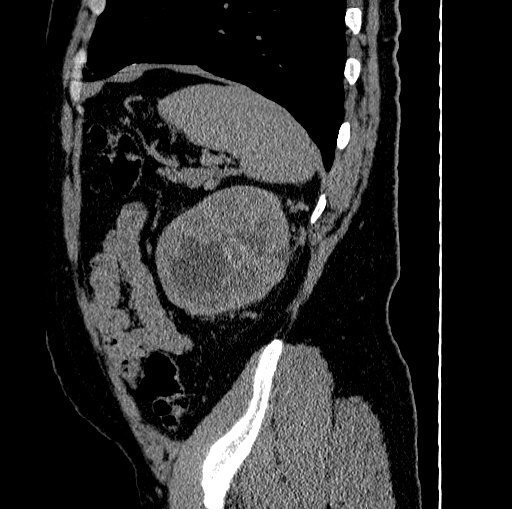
Sagittal reformat of a contrast-enhanced CT (delayed phase), soft-tissue window (W 300, L 70).
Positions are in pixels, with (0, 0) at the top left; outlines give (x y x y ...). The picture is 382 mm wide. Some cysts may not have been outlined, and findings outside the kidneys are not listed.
A left renal mass is seen (110 mm in long axis); outline (237 185 256 188 280 204 289 227 291 253 283 276 261 299 238 309 212 316 187 313 168 299 157 271 156 249 163 229 179 213 218 190). The picture shows the left kidney, outline (257 188 274 193 278 198 279 203 264 193 261 192).
Pathology of the left renal mass: renal cell carcinoma of the clear cell type.